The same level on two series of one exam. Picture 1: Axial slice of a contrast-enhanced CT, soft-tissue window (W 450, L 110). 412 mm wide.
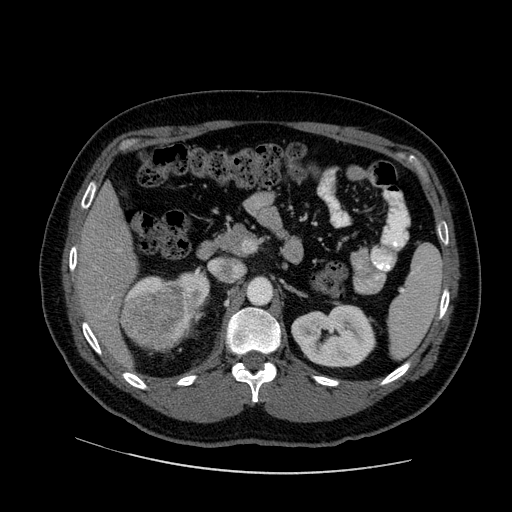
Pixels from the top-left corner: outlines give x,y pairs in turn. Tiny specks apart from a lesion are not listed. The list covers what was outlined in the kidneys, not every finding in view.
The region outlined for the mass in the right kidney is seen; outline (166,285,182,294,185,303,184,320,191,325,187,335,170,349,144,349,131,341,122,328,122,309,131,297,143,291,156,291). The picture shows the right kidney, about 160 HU; outline (196,270,206,275,210,284,209,294,198,317,191,324,185,320,186,303,182,294,166,284,153,291,143,291,125,300,131,286,148,276,173,280,181,273). The picture shows the left kidney, 70 × 51 mm, about 175 HU; outline (342,305,361,309,371,327,375,343,373,349,359,363,349,366,329,366,315,363,303,353,292,335,291,327,295,318,309,312,319,311,327,315).
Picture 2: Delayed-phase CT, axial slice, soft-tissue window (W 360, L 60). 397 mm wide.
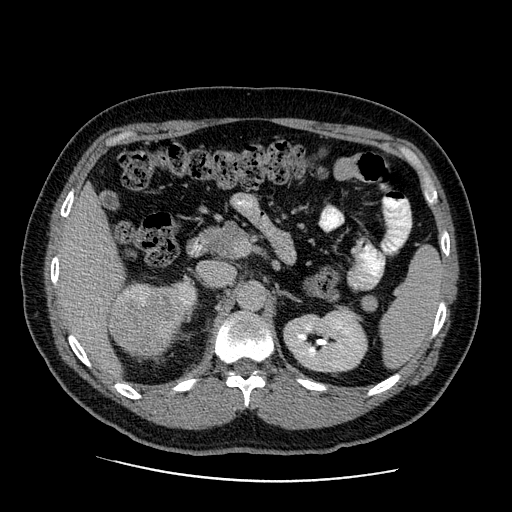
The picture shows the right kidney (part 1 of 2), mean 115 HU; outline (141,282,156,286,124,303,111,313,117,296,130,284). Right kidney (part 2 of 2): outline (183,279,189,279,196,289,196,299,195,302,193,297,189,297,187,292,177,286,170,286,170,285,176,281,181,281). Region outlined for the mass in the right kidney: outline (152,287,177,287,193,297,194,304,180,325,178,339,159,356,132,356,110,335,109,320,113,311). The picture shows the left kidney, 68 × 52 mm, about 125 HU; outline (341,308,358,315,366,336,367,349,360,363,353,369,337,372,309,369,298,363,284,342,285,324,306,314,321,317).
Tissue diagnosis of the mass in the right kidney: clear cell renal cell carcinoma.